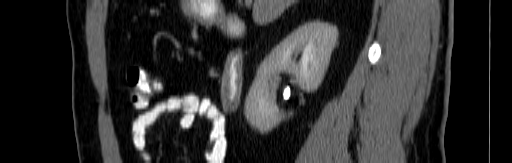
Sagittal reformat of a contrast-enhanced CT (delayed phase), soft-tissue window (W 450, L 110).
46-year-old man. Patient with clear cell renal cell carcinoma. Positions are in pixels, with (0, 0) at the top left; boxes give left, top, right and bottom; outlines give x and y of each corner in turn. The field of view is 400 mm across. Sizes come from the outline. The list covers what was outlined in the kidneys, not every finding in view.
- Right kidney (part 1 of 2): 1.1 × 0.9 cm; <box>281 86 291 98</box>
- Right kidney (part 2 of 2): about 130 HU; <outline>319 19 337 26 338 43 331 54 318 88 312 92 303 92 292 85 287 74 281 74 275 101 280 107 287 112 291 110 293 114 267 133 255 130 245 117 244 103 258 64 278 42 304 22</outline>